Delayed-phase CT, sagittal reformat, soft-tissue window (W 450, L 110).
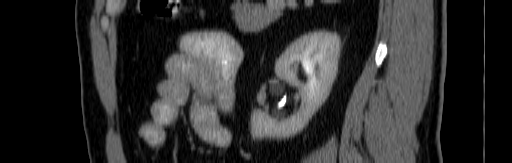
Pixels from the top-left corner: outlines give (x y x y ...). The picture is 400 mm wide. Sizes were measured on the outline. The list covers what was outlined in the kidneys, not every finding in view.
- Left kidney: outline (324 29 336 32 342 43 338 72 321 107 294 136 284 136 279 140 272 136 255 139 251 132 253 109 267 109 271 114 282 98 275 92 276 58 290 42 305 32)